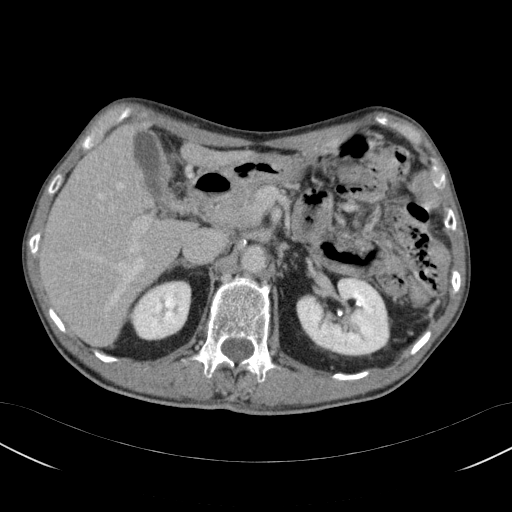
Axial slice of a contrast-enhanced CT, soft-tissue window (W 400, L 50).
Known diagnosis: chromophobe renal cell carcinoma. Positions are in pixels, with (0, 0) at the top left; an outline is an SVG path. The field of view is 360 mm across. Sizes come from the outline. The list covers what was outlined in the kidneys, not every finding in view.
- Right kidney: 51 × 36 mm, averaging 160 HU; outline M171 280L186 282L191 289L187 319L180 330L164 338L150 340L135 334L130 315L141 295L150 288Z
- Left kidney: 71 × 56 mm; outline M340 278L364 280L383 300L389 332L386 345L364 355H344L321 348L303 330L296 314V302L305 294L330 285L335 287Z